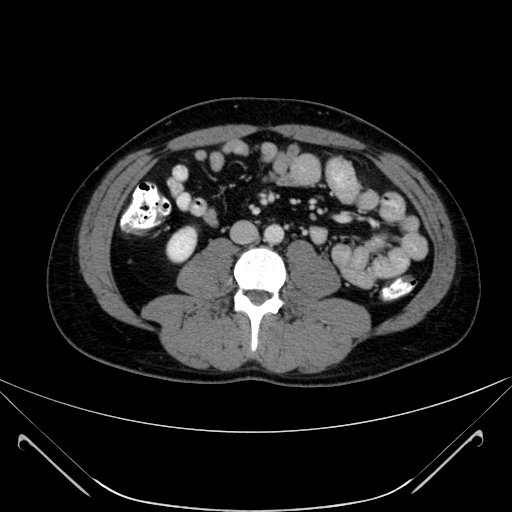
Picture 1: Contrast-enhanced CT (venous phase), axial slice, soft-tissue window (W 360, L 60).
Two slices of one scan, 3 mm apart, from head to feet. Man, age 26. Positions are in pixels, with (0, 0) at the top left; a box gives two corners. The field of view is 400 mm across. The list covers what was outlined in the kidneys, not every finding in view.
The right kidney is seen (32 × 21 mm, averaging 175 HU); box x1=166 y1=226 x2=197 y2=262.
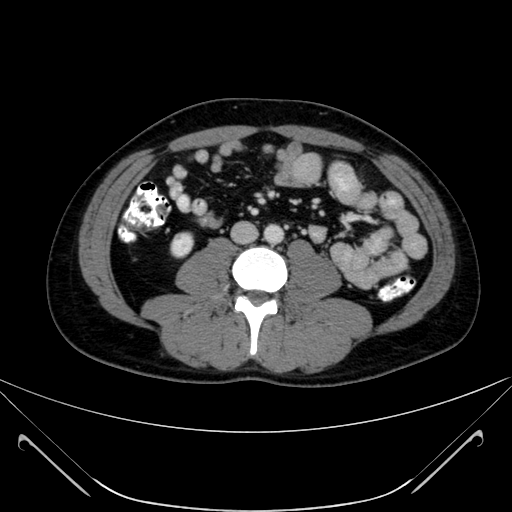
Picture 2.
The right kidney is seen (23 × 17 mm, about 155 HU); box x1=170 y1=232 x2=193 y2=257.